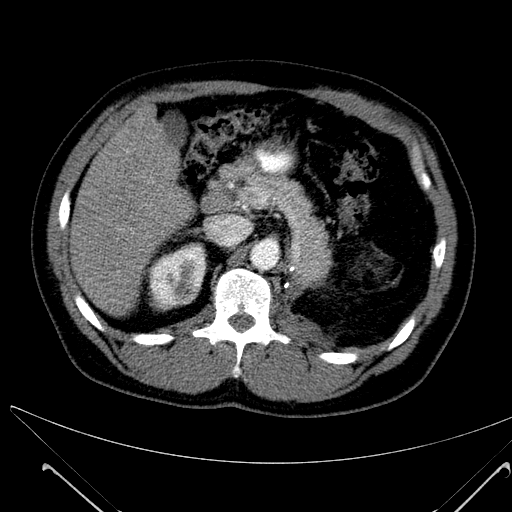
Picture 1: Contrast-enhanced CT, axial slice, soft-tissue window.
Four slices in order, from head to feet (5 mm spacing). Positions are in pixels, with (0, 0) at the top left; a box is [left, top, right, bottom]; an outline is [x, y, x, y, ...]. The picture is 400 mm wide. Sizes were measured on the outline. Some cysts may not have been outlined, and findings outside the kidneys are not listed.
FINDINGS:
1. The right kidney is seen (63 × 44 mm); outline [188, 243, 200, 243, 204, 248, 206, 267, 201, 288, 195, 299, 165, 311, 152, 308, 149, 304, 147, 274, 149, 267, 164, 253].
2. The outer part of the cyst in the left kidney is seen (11 × 7 mm); outline [383, 267, 384, 269, 386, 270, 386, 272, 382, 275, 377, 275, 374, 272, 373, 269, 374, 268].
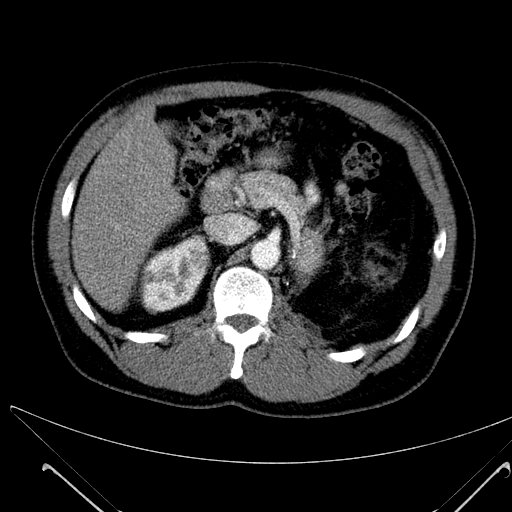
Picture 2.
FINDINGS:
1. The right kidney is seen (72 mm in long axis); outline [188, 237, 202, 237, 207, 248, 195, 245, 190, 249, 187, 258, 189, 265, 206, 270, 192, 299, 169, 310, 149, 312, 142, 305, 139, 293, 139, 278, 147, 259, 156, 252].
2. A right renal cyst is seen (20 mm in long axis); outline [195, 246, 205, 247, 209, 253, 210, 264, 206, 269, 198, 269, 189, 264, 189, 251].
3. The picture shows the outer part of the cyst in the left kidney, 29 × 18 mm; outline [370, 260, 374, 264, 381, 265, 390, 272, 396, 269, 396, 278, 391, 286, 384, 287, 374, 286, 364, 281, 362, 273, 363, 261].
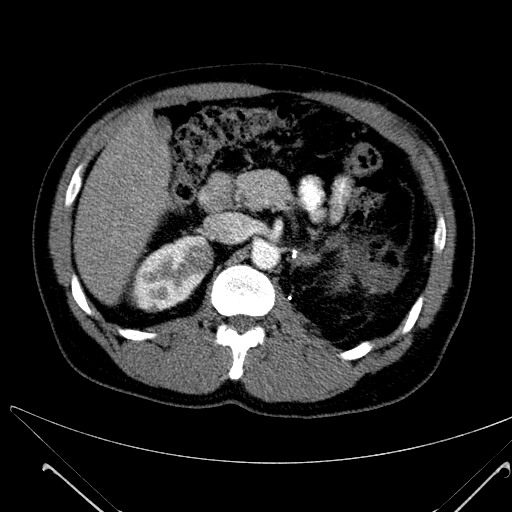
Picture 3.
FINDINGS:
1. Edge of the cyst in the right kidney: 10 × 4 mm; box [130, 294, 136, 305].
2. Right kidney: 76 mm in long axis; outline [182, 236, 204, 237, 207, 242, 188, 246, 182, 256, 188, 272, 204, 275, 189, 299, 158, 311, 155, 303, 147, 311, 136, 307, 132, 287, 140, 261, 150, 252].
3. Right renal cyst: 28 × 24 mm; outline [205, 242, 208, 244, 213, 252, 212, 266, 205, 274, 192, 274, 188, 271, 184, 263, 184, 252, 189, 246].
4. The picture shows the left kidney, 16 × 11 mm; outline [339, 273, 343, 273, 347, 277, 346, 283, 340, 289, 337, 290, 333, 290, 331, 286, 331, 282, 334, 279, 335, 274].
5. Cyst or adjoining cysts in the left kidney: 50 × 27 mm; outline [364, 239, 370, 249, 370, 260, 379, 260, 389, 267, 401, 268, 402, 274, 394, 290, 372, 293, 362, 286, 342, 257, 351, 243].
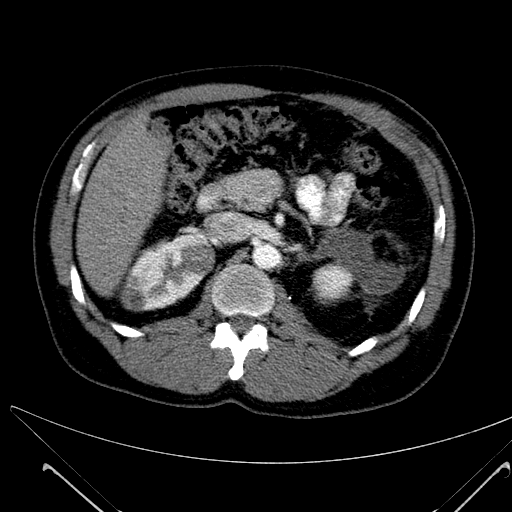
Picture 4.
FINDINGS:
1. The picture shows a cyst in the right kidney, 26 × 20 mm; outline [126, 281, 132, 281, 137, 284, 146, 297, 146, 302, 143, 308, 139, 311, 134, 311, 123, 307, 117, 296, 116, 292, 121, 283].
2. The picture shows the right kidney, outline [179, 234, 204, 235, 208, 243, 194, 241, 180, 249, 185, 271, 190, 275, 204, 276, 184, 298, 172, 304, 142, 310, 147, 301, 144, 292, 135, 282, 125, 280, 140, 252, 160, 239, 171, 240].
3. Right renal cyst: 29 × 28 mm; outline [194, 242, 203, 242, 211, 245, 214, 252, 214, 262, 212, 269, 204, 275, 187, 273, 181, 258, 181, 249, 184, 246].
4. The left kidney is seen (36 × 32 mm); outline [328, 263, 341, 264, 348, 268, 354, 279, 348, 295, 343, 299, 327, 304, 314, 299, 311, 286, 314, 271].
5. Cyst or adjoining cysts in the left kidney: 59 × 36 mm; outline [350, 230, 371, 235, 375, 258, 405, 268, 403, 279, 394, 290, 381, 295, 366, 293, 343, 264, 339, 249].